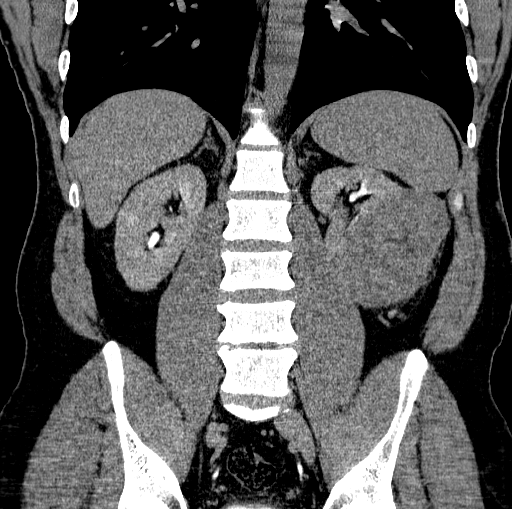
Delayed-phase CT, coronal reformat, soft-tissue window (W 300, L 70).
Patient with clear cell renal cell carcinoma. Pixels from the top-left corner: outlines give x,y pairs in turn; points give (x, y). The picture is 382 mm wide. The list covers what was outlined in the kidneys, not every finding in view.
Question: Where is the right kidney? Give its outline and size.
Answer: Outline (190,163,201,170,206,183,204,206,188,243,166,276,154,288,145,291,132,289,117,267,114,245,118,213,137,184,165,170), 10.4 cm in long axis, about 90 HU.
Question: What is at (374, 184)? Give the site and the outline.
Answer: Left kidney, averaging 80 HU; outline (361,164,379,170,399,184,401,188,398,191,383,194,364,205,339,234,336,242,327,247,325,239,329,223,314,207,311,197,312,183,317,173,328,168,353,167).
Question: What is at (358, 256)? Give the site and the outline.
Answer: Tumor in the left kidney, 10.1 × 7.2 cm, mean 55 HU; outline (403,188,427,190,434,193,436,197,444,200,445,211,449,220,448,228,440,244,438,252,432,259,425,284,421,285,413,296,404,302,378,307,365,307,354,301,340,277,329,247,336,242,339,235,352,221,364,205,383,195,396,192).